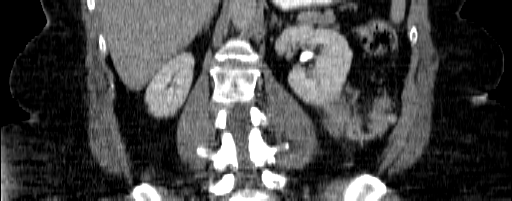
Coronal reformat of a contrast-enhanced CT (delayed phase), soft-tissue window (W 400, L 90).
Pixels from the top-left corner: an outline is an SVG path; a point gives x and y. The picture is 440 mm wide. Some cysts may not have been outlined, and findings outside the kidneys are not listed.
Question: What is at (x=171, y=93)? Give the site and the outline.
Answer: Right kidney, 6.3 cm in long axis, averaging 155 HU; outline M182 52L190 53L194 58L192 81L186 99L171 116L153 115L145 100L149 82L162 64Z.
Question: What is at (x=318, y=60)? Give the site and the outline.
Answer: Left kidney, 7.6 × 6.0 cm; outline M297 23L318 29H335L346 37L352 59L340 94L327 99L321 107L306 104L290 86L288 73L302 51L297 50L289 60L277 54L276 38L286 26Z.
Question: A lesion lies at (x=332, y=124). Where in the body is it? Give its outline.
Answer: Edge of the tumor in the left kidney, 6.2 cm in long axis; outline M334 96H342L351 109L355 108L356 112L359 114L361 130L366 134L368 131V114L374 106V100L386 96L390 103V109L386 112L391 114L392 124L388 126L382 133L377 135L371 133L366 139L360 142L348 139L342 134L339 136H333L323 124L322 120L326 115L323 105L327 99Z.